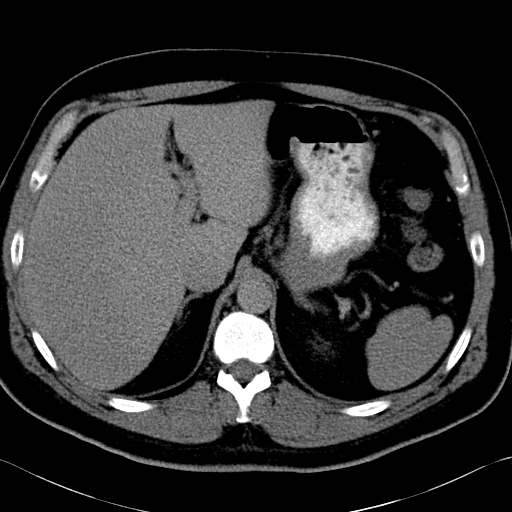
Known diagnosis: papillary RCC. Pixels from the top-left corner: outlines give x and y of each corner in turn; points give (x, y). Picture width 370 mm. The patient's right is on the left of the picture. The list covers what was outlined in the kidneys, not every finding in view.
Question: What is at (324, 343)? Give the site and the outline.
Answer: Left kidney; <outline>323 341 325 341 328 342 329 344 327 349 321 351 314 348 313 343 314 342 315 344 321 346 322 344</outline>.
Delayed-phase CT, axial slice, soft-tissue window.